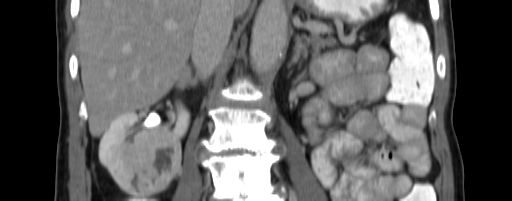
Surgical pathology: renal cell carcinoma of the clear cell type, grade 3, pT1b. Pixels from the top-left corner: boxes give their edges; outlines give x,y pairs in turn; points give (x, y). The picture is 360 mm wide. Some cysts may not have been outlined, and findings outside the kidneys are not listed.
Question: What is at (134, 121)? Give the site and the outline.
Answer: Right kidney; outline (177,98,190,113,186,132,180,140,169,128,156,125,126,137,117,147,113,159,118,187,99,162,100,136,121,113,153,111,166,101,173,102).
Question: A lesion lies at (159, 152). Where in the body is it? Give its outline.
Answer: Mass in the right kidney, 5.5 cm in long axis; outline (163,126,178,137,181,151,181,170,169,187,149,196,136,196,120,189,114,171,114,158,119,145,128,135,144,128).
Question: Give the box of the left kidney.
Answer: Box (left=320, top=111, right=330, bottom=123), 1.0 cm in long axis.
Contrast-enhanced CT, coronal reformat, soft-tissue window.